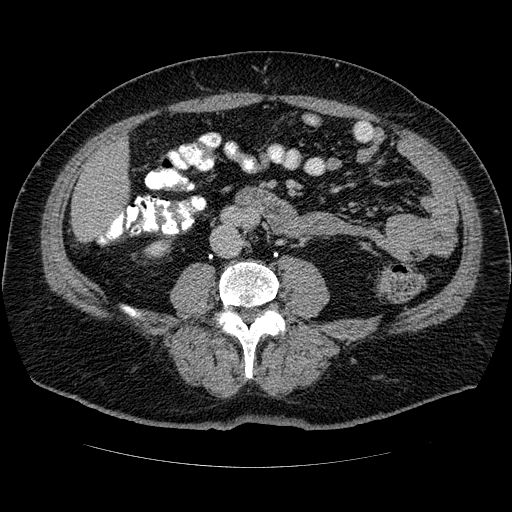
Picture 1: Axial slice of a delayed-phase CT, soft-tissue window.
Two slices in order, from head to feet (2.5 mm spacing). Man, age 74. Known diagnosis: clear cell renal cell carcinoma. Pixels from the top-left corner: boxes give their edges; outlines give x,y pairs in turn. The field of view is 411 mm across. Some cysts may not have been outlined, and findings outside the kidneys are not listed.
- Right kidney: 23 × 14 mm; outline (161,239,169,241,169,250,159,258,149,258,143,252,143,249,154,241)
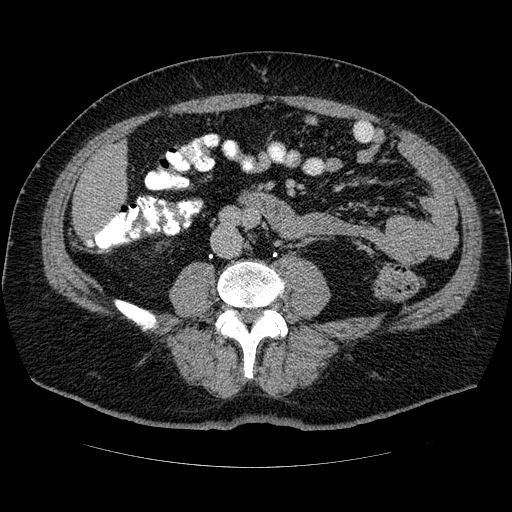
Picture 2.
- Right kidney: 6 × 4 mm; box (left=155, top=245, right=161, bottom=250)